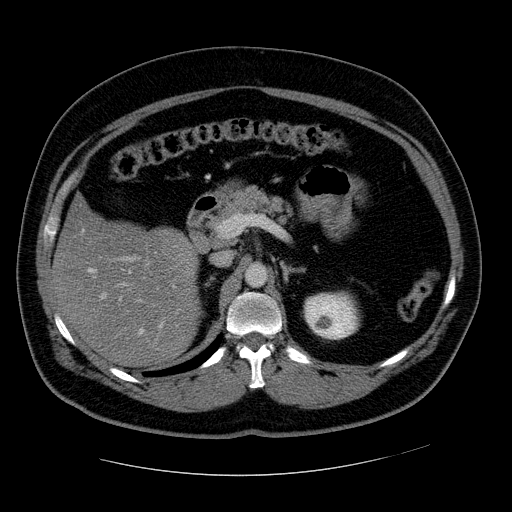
Picture 1: Contrast-enhanced CT, axial slice, soft-tissue window.
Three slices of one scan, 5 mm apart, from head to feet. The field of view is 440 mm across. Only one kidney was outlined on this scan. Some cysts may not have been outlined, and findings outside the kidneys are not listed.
A mass in the upper pole of the left kidney is seen (16 × 13 mm). Left kidney: 54 × 47 mm.
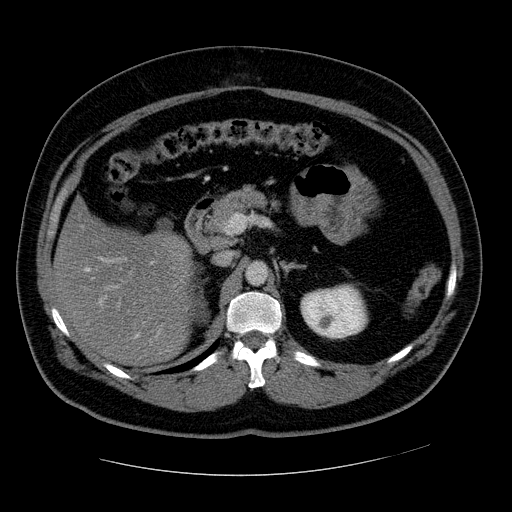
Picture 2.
Mass in the upper pole of the left kidney: 15 × 11 mm. The left kidney is seen (62 mm in long axis).
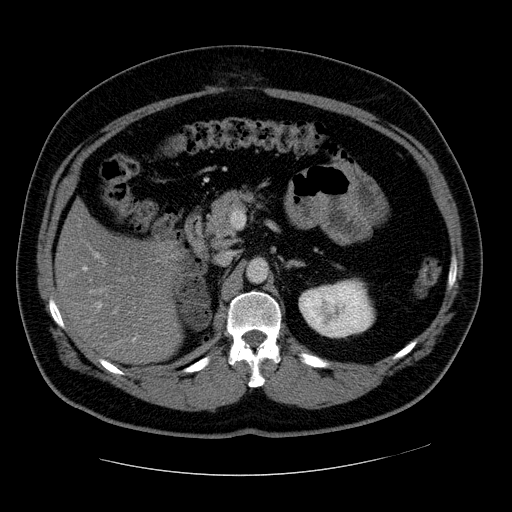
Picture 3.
The outer part of the mass in the upper pole of the left kidney is seen (8 × 5 mm). The left kidney is seen (69 × 55 mm).